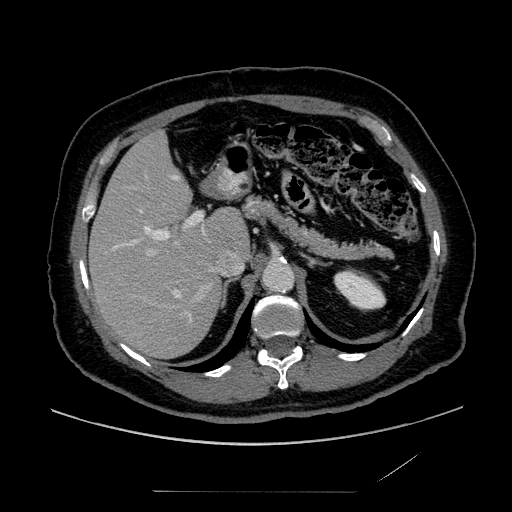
Axial slice of a contrast-enhanced CT, soft-tissue window.
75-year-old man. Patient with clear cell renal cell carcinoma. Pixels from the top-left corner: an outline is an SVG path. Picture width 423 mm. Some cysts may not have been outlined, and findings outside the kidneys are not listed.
The left kidney is seen (48 mm in long axis); outline M339 271H353L368 276L377 282L383 291L386 300L384 306L377 309L362 310L350 304L334 283L335 273Z.